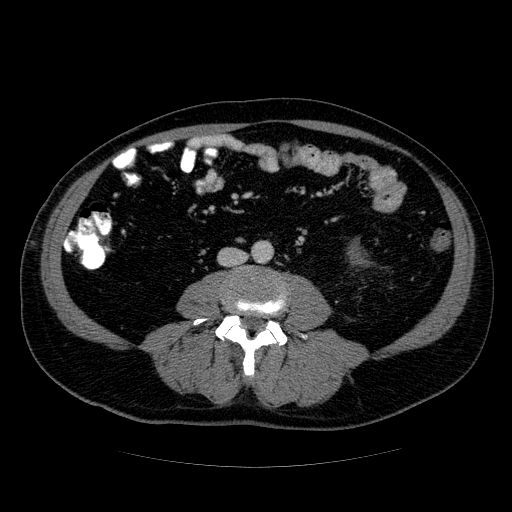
Picture 1: Venous-phase CT, axial slice, soft-tissue window (W 400, L 90).
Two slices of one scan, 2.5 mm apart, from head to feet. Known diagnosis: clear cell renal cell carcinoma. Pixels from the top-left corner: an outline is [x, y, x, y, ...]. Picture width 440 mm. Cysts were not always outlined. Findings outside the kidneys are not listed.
FINDINGS: Outer part of the tumor in the left kidney: 28 × 18 mm; outline [355, 237, 359, 237, 360, 245, 366, 251, 367, 258, 373, 262, 373, 264, 364, 267, 352, 265, 349, 263, 347, 255, 347, 248, 349, 243].
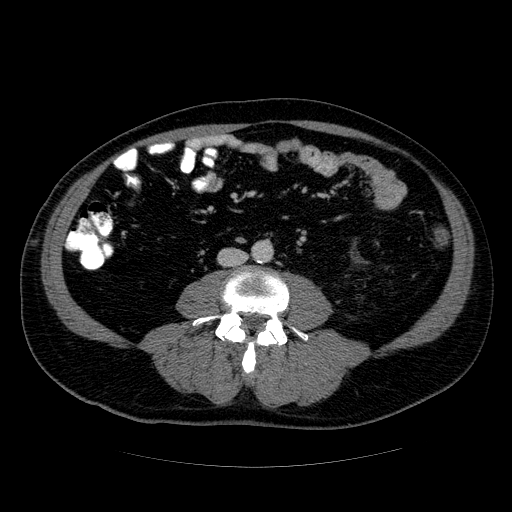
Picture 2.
FINDINGS: Edge of the tumor in the left kidney: 21 × 8 mm; outline [354, 241, 355, 249, 364, 263, 354, 263, 350, 252].